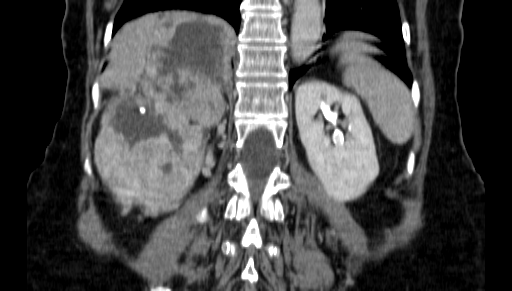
Coronal reformat of a delayed-phase CT, soft-tissue window (W 400, L 90).
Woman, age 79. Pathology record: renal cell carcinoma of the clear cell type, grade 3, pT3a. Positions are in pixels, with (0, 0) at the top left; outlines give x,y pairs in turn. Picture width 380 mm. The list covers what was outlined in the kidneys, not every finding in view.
| Finding | Details | Position |
|---|---|---|
| Right kidney | 28 × 14 mm, averaging 140 HU | outline (110,188,130,188,142,194,143,205,130,203,127,205,121,205,116,201) |
| Mass in the right kidney | 152 × 80 mm, averaging 90 HU | outline (168,22,222,22,231,30,233,37,229,64,231,76,221,89,225,103,224,112,220,121,205,132,203,161,192,187,174,209,162,213,151,213,144,207,140,192,130,187,108,187,97,169,94,149,105,113,122,99,142,94,143,81,147,76,149,57,157,43,160,28) |
| Left kidney | 96 × 52 mm, averaging 185 HU | outline (307,79,325,81,355,95,371,129,378,172,367,189,355,199,337,201,330,197,307,159,296,122,295,92) |